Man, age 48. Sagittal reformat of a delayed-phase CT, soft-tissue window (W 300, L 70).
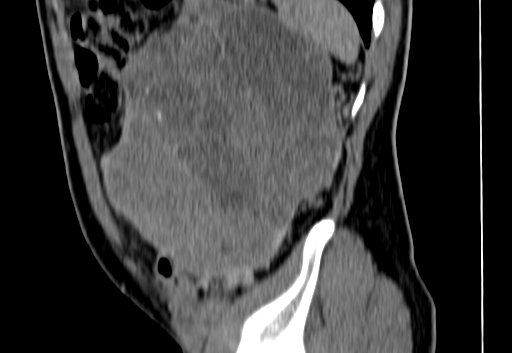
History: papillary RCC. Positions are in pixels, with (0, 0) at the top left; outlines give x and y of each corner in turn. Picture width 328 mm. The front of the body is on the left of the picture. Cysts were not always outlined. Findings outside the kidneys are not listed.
A part of the tumor in the left kidney at the edge of the picture is seen; <outline>248 0 258 2 274 11 283 23 313 40 329 54 331 89 337 103 336 118 341 144 323 188 315 198 302 201 298 206 278 253 268 267 243 273 240 277 225 282 206 282 179 267 146 241 130 221 117 214 106 196 102 165 104 157 122 136 120 120 125 108 125 97 120 82 129 53 141 46 147 38 157 31 169 30 178 24 197 21 202 9 211 1</outline>.